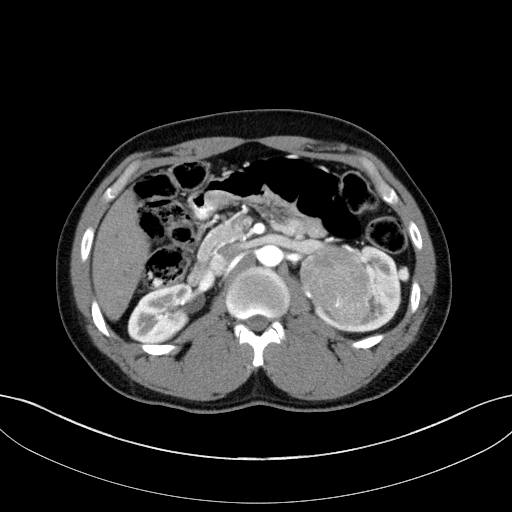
Picture 1: Contrast-enhanced CT (arterial phase), axial slice, soft-tissue window (W 350, L 50).
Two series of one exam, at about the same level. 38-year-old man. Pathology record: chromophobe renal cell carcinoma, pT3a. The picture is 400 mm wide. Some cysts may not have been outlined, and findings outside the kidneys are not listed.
The picture shows the right kidney, 6.1 × 3.9 cm. A left renal mass is seen (6.7 cm in long axis, mean 95 HU). The picture shows the left kidney.
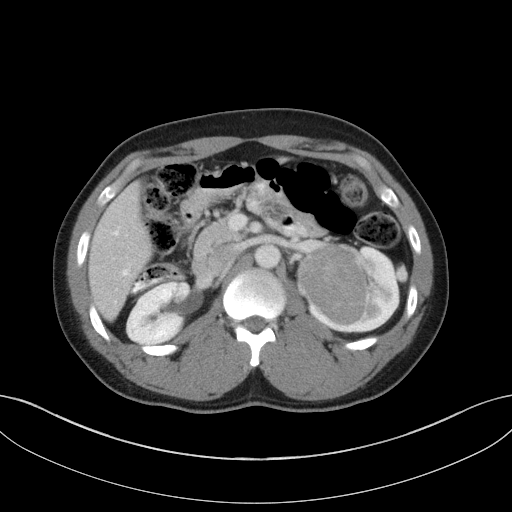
Picture 2: Venous-phase CT, axial slice, soft-tissue window (W 400, L 50).
The picture shows the right kidney, 6.3 cm in long axis. Left renal mass: 6.5 × 5.3 cm, mean 80 HU. The left kidney is seen (about 160 HU).
Mean attenuation of the left renal mass: 95 HU on picture 1 (arterial phase) and 80 HU on picture 2 (venous phase).